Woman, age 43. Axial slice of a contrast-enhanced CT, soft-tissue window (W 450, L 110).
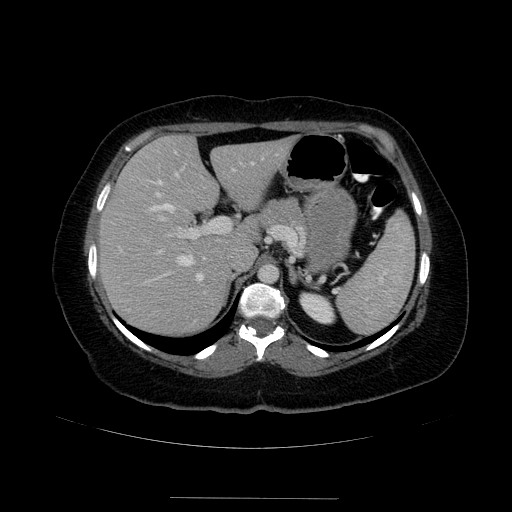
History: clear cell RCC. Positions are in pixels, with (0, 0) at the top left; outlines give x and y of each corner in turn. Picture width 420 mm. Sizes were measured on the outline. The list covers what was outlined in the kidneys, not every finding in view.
- Left kidney: 37 mm in long axis, averaging 195 HU; <outline>302 292 309 292 325 296 334 309 336 316 335 322 330 324 323 324 315 321 305 313 299 302 299 294</outline>